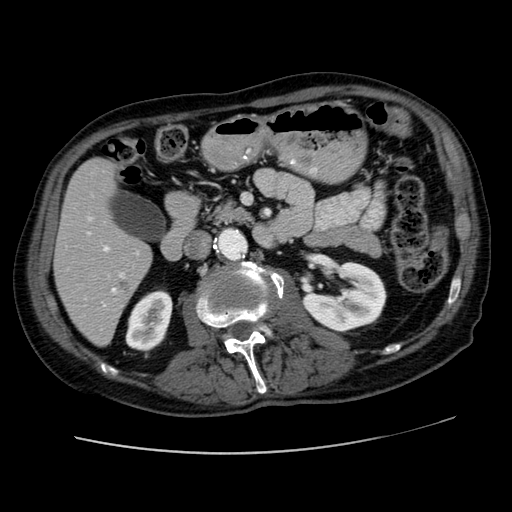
Picture 1: Contrast-enhanced CT, axial slice, soft-tissue window.
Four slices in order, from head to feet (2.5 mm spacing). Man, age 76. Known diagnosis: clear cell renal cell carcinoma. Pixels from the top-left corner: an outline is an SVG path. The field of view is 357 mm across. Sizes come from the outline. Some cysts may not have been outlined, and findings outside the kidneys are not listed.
The picture shows the right kidney, 47 mm in long axis; outline M152 291H166L171 298L172 309L165 338L152 349H133L126 343L125 337L128 318L135 303Z. The left kidney is seen (58 mm in long axis); outline M346 262L359 263L378 274L383 284L385 300L379 316L370 323L345 330H336L319 323L305 308L303 297L312 293L340 294L342 288L353 285L340 276L339 267Z.
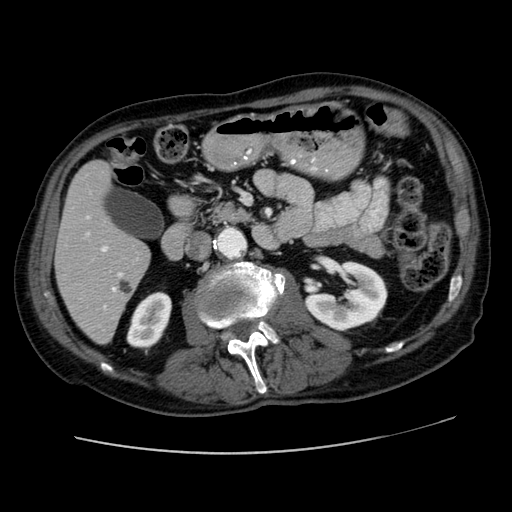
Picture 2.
The picture shows the right kidney, 44 × 27 mm; outline M156 291L165 293L171 300V310L168 324L160 339L151 346L136 347L129 345L126 337L135 307L141 299Z. The picture shows the left kidney, outline M352 261L381 276L386 297L383 308L371 321L340 330L319 321L308 309L305 299L320 293L342 296L354 281L350 277L340 275L339 270L343 262Z.
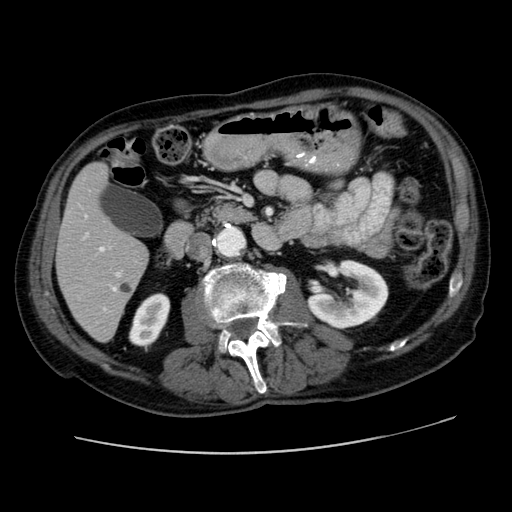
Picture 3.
Right kidney: 41 × 23 mm; outline M154 294L165 295L170 303L169 313L156 341L145 345L133 344L128 337L134 313L141 302Z. Left kidney: outline M344 260H352L363 263L381 274L387 287V297L381 310L367 321L341 328L332 326L315 316L308 300L312 295L324 290L344 298L354 287L355 283L340 272V263Z.
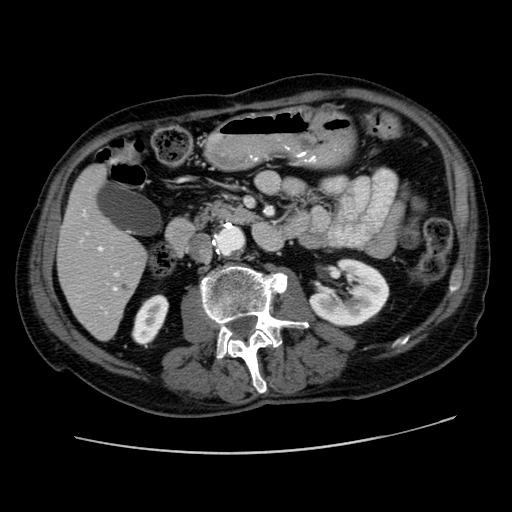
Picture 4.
The picture shows the right kidney, 38 × 20 mm; outline M155 295L164 296L168 301V310L165 321L153 341L145 344L134 342L131 337L135 314L142 303Z. Left kidney: 56 mm in long axis; outline M343 259L357 260L378 270L388 288L387 298L381 310L366 321L355 325L333 324L319 317L310 303L311 296L326 288L333 290L343 298L345 297L348 288L354 282L347 279L338 266L339 261Z.